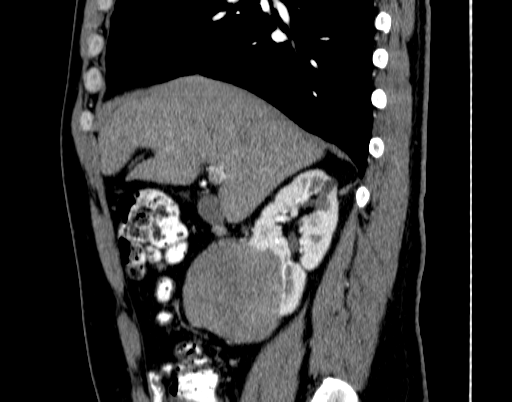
Arterial-phase CT, sagittal reformat, soft-tissue window (W 300, L 70).
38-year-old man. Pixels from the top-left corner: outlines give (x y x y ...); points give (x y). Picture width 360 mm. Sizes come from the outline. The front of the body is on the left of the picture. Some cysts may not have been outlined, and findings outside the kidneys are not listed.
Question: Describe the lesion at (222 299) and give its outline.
Answer: Mass in the right kidney, 7.7 cm in long axis; outline (226 237 243 239 269 254 278 264 283 280 276 326 267 337 250 343 234 343 205 328 193 326 184 309 183 287 189 268 211 244).
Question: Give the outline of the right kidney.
Answer: Outline (309 169 321 169 330 178 323 182 323 192 326 194 336 186 338 204 336 226 330 245 318 266 307 271 299 305 292 313 280 316 279 309 283 298 284 281 279 264 269 254 251 245 247 239 250 236 262 210 272 202 278 190 288 184 299 173).
Tissue diagnosis of the mass in the right kidney: chromophobe renal cell carcinoma.